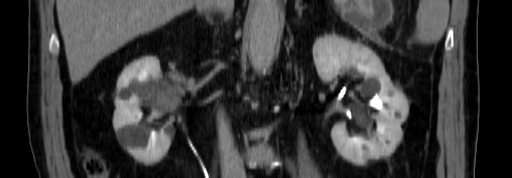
Contrast-enhanced CT, coronal reformat, soft-tissue window (W 450, L 110).
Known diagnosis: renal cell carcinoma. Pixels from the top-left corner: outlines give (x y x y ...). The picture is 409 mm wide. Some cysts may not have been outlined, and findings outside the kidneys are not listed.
[{"finding": "cyst in the lower pole of the right kidney", "details": "2.7 × 2.0 cm, averaging 15 HU", "outline": "(123 125 143 125 148 128 149 132 148 140 145 148 142 149 139 147 136 149 134 149 130 146 123 146 121 145 116 136 116 132 118 129)"}, {"finding": "right kidney", "details": "about 160 HU", "outline": "(142 56 157 57 163 74 169 70 168 63 172 63 173 67 171 80 162 77 155 80 148 77 140 80 134 77 128 86 120 88 116 94 120 99 128 100 134 94 142 104 146 115 149 114 150 107 161 113 161 117 154 119 159 125 169 116 173 116 172 123 162 129 163 133 172 138 170 146 161 161 151 165 135 161 124 148 129 147 135 150 139 147 145 149 150 136 148 128 142 124 124 124 115 130 112 123 116 79 124 66 131 60)"}, {"finding": "cyst or adjoining cysts in the middle part of the right kidney", "details": "5.2 cm in long axis", "outline": "(134 78 140 81 147 78 155 81 165 78 178 85 182 92 180 104 175 111 163 114 143 105 134 93 128 99 120 99 117 94 120 88 128 86)"}, {"finding": "left kidney", "outline": "(333 31 366 44 375 50 393 83 402 88 409 100 407 118 401 125 402 140 387 158 356 165 338 155 333 145 332 125 346 117 343 112 333 110 341 87 346 85 347 89 353 91 356 85 360 85 354 92 357 99 363 103 379 92 381 84 377 77 363 79 345 74 330 89 329 85 318 78 314 65 312 48 319 35)"}, {"finding": "left renal cyst", "details": "1.9 cm in long axis, about 15 HU", "outline": "(365 78 377 78 380 84 380 90 379 92 372 96 363 96 360 92 361 82)"}]